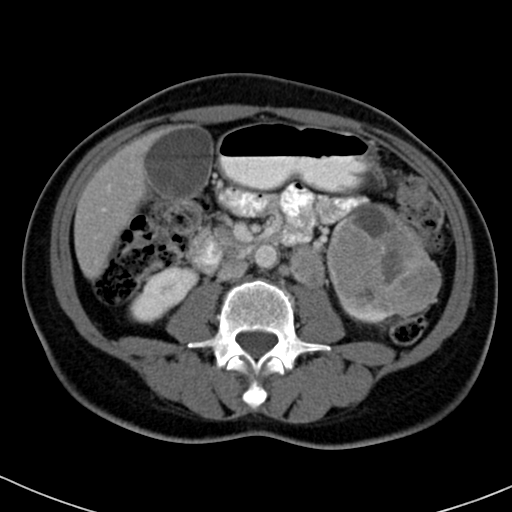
Picture 1: Axial slice of a venous-phase CT, soft-tissue window (W 450, L 110).
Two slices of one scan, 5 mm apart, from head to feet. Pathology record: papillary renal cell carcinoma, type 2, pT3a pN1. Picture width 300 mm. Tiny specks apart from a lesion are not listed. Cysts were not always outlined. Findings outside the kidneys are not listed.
Right kidney: 48 mm in long axis. The left kidney is seen. Mass in the left kidney: 74 mm in long axis.
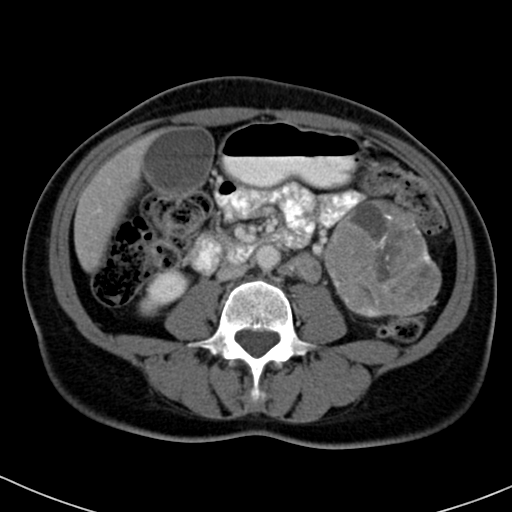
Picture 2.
The right kidney is seen (36 × 20 mm). The left kidney is seen. A mass in the left kidney is seen (75 × 60 mm).